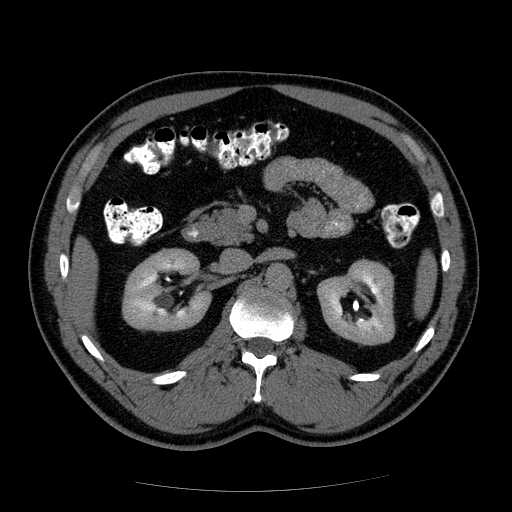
Picture 1: Axial slice of a contrast-enhanced CT (delayed phase), soft-tissue window.
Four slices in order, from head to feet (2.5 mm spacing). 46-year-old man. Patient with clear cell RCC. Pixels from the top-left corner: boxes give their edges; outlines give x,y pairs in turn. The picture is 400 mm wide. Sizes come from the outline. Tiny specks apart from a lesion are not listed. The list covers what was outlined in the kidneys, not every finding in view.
| Finding | Details | Position |
|---|---|---|
| Right kidney (part 1 of 2) | 76 mm in long axis | outline (177,248,194,253,199,260,211,295,210,303,199,323,179,330,158,332,139,330,124,321,122,299,125,283,138,263,162,249) |
| Right kidney (part 2 of 2) | 5 mm in long axis | box (left=179, top=290, right=183, bottom=295) |
| Left kidney | 72 mm in long axis | outline (363,258,381,263,394,277,394,336,388,342,376,345,359,345,331,331,325,323,317,295,317,286,321,280,345,274,352,262) |
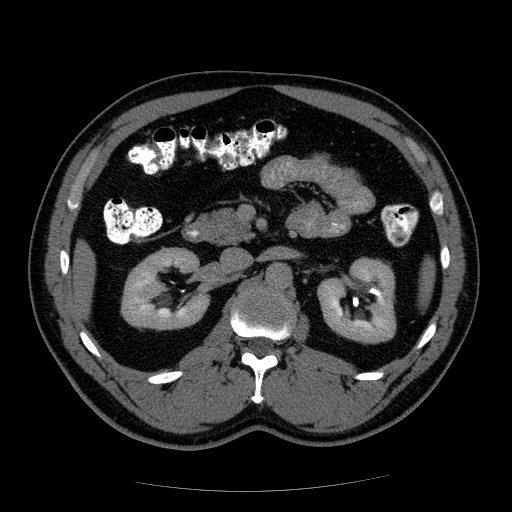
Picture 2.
| Finding | Details | Position |
|---|---|---|
| Right kidney (part 1 of 2) | 76 × 65 mm | outline (162,248,182,248,193,252,198,257,210,297,202,319,189,326,164,330,141,329,127,323,120,313,125,281,133,267) |
| Right kidney (part 2 of 2) | 6 × 3 mm | box (left=169, top=280, right=175, bottom=284) |
| Left kidney | 72 × 68 mm | outline (361,257,387,263,395,279,395,334,391,339,375,344,356,342,332,331,325,323,317,288,324,278,348,274,351,263) |
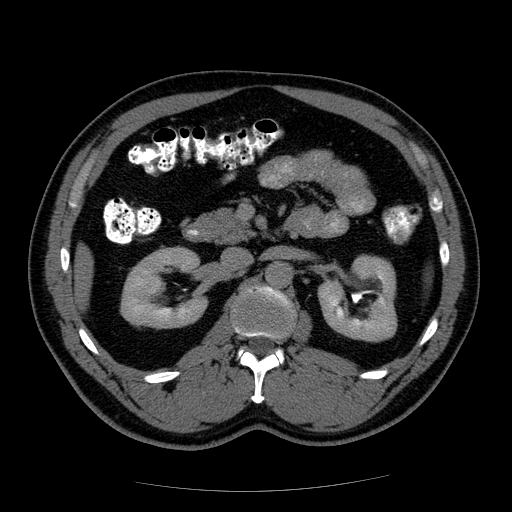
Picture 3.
| Finding | Details | Position |
|---|---|---|
| Right kidney | 77 × 65 mm | outline (177,246,199,255,207,304,195,323,158,329,135,326,121,315,119,309,124,282,130,270,140,259,162,247) |
| Left kidney | 71 mm in long axis | outline (363,253,386,259,392,265,396,276,394,301,396,331,394,336,378,342,352,339,334,331,325,321,317,293,318,287,325,279,343,272,348,272,353,259) |
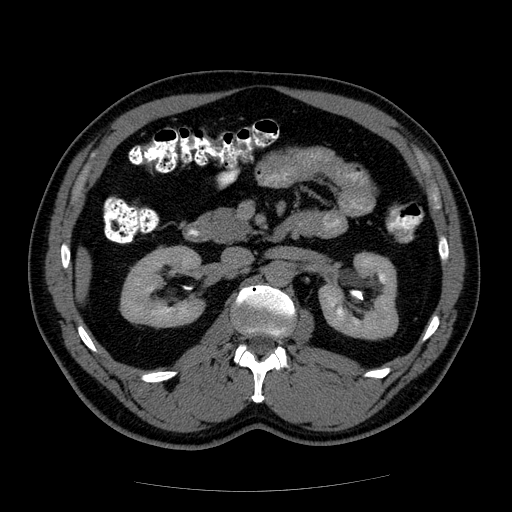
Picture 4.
| Finding | Details | Position |
|---|---|---|
| Right kidney | 77 × 64 mm | outline (181,245,198,252,201,259,202,278,178,275,168,278,164,275,166,284,156,292,157,296,162,298,167,295,168,289,174,289,174,296,182,300,188,293,181,285,193,284,192,291,202,291,200,297,205,303,203,312,196,320,177,326,157,328,131,323,121,315,119,305,122,287,131,267,138,260,160,247) |
| Left kidney | 71 × 65 mm | outline (359,252,372,252,386,257,396,271,396,331,391,336,376,340,354,338,329,325,318,297,318,291,326,280,353,270,354,255) |